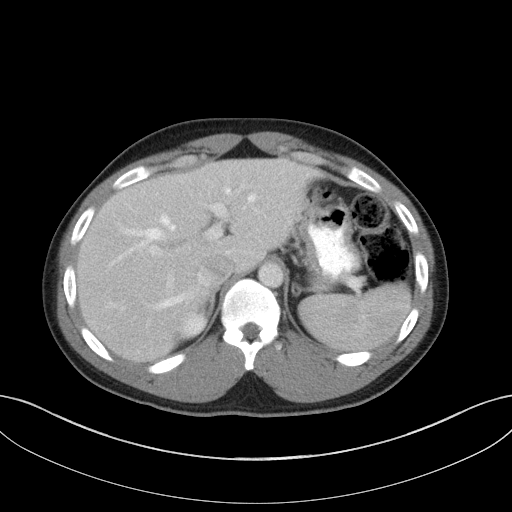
Picture 1: Contrast-enhanced CT (venous phase), axial slice, soft-tissue window (W 400, L 50).
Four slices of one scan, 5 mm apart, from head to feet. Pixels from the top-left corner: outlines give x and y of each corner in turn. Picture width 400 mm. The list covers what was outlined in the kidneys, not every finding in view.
The right kidney is seen (25 × 17 mm, mean 160 HU); <outline>192 313 203 313 206 318 206 322 202 331 191 338 184 338 181 334 181 328 184 319</outline>.
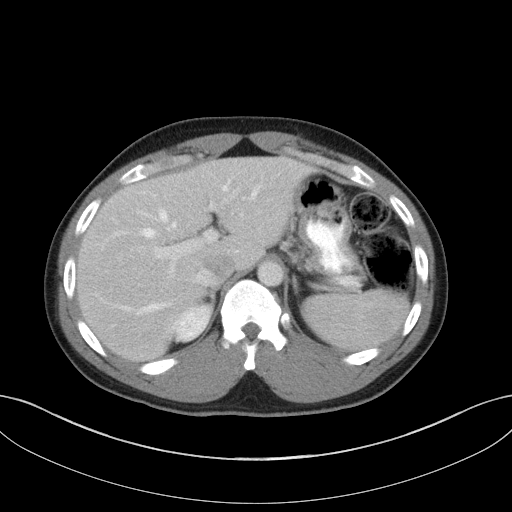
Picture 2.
The picture shows the right kidney, 40 mm in long axis, averaging 175 HU; <outline>200 303 211 305 212 309 208 323 198 337 186 342 173 340 168 326 181 311</outline>.
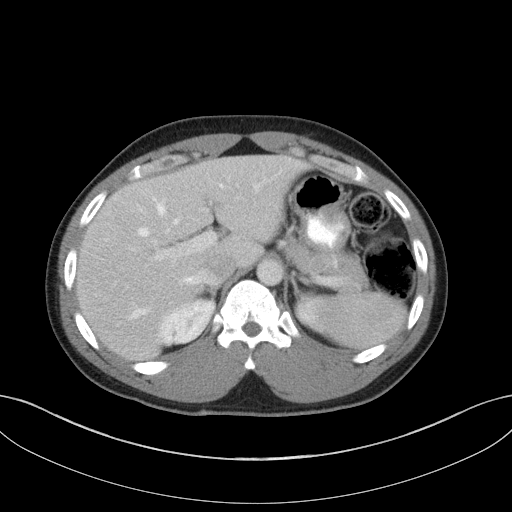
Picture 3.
The right kidney is seen (53 × 29 mm, averaging 175 HU); <outline>197 298 214 300 215 306 211 318 196 338 187 343 169 346 160 343 157 336 157 327 164 315 181 304</outline>. The picture shows the left kidney, 31 × 20 mm, averaging 135 HU; <outline>304 293 310 293 319 296 316 330 300 323 295 314 295 303</outline>.
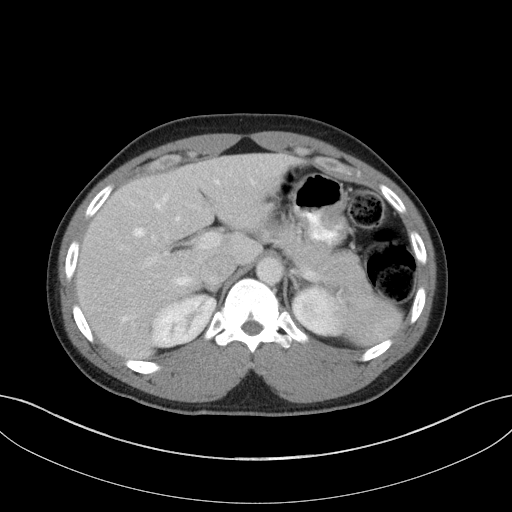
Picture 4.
The picture shows the right kidney, 61 × 34 mm, about 175 HU; <outline>194 294 206 294 215 298 216 303 214 311 204 330 195 338 173 347 153 345 152 325 160 308</outline>. Left kidney: 48 × 38 mm, mean 160 HU; <outline>315 284 339 292 345 321 343 333 337 336 322 336 303 327 292 309 291 303 297 292</outline>.